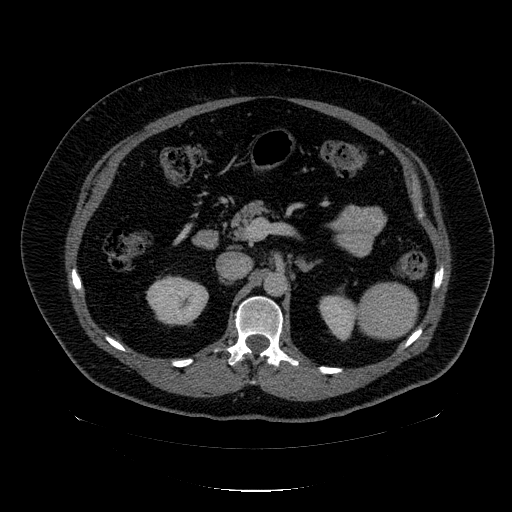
Picture 1: Axial slice of a contrast-enhanced CT, soft-tissue window (W 450, L 110).
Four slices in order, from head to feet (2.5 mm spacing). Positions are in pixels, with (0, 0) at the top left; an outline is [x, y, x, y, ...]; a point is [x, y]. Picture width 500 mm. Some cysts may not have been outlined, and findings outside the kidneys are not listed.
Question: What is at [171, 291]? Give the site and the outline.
Answer: Right kidney, 62 × 49 mm, mean 140 HU; outline [171, 276, 194, 281, 206, 289, 206, 305, 187, 325, 165, 324, 155, 318, 146, 298, 148, 288, 156, 280].
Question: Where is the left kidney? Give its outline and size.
Answer: Outline [337, 294, 355, 303, 355, 321, 349, 339, 340, 340, 330, 332, 320, 314, 318, 306, 321, 297], 49 mm in long axis, averaging 135 HU.
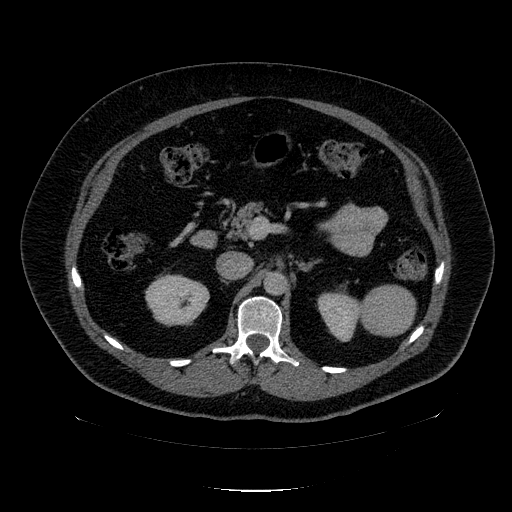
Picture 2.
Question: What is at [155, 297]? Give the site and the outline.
Answer: Right kidney, 64 × 52 mm, mean 140 HU; outline [179, 274, 206, 287, 209, 299, 193, 322, 187, 325, 167, 326, 154, 320, 145, 300, 145, 291, 158, 277].
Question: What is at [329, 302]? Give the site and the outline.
Answer: Left kidney, 54 × 41 mm, mean 135 HU; outline [341, 292, 359, 300, 359, 318, 352, 337, 348, 341, 340, 341, 329, 332, 317, 306, 317, 298, 321, 293].
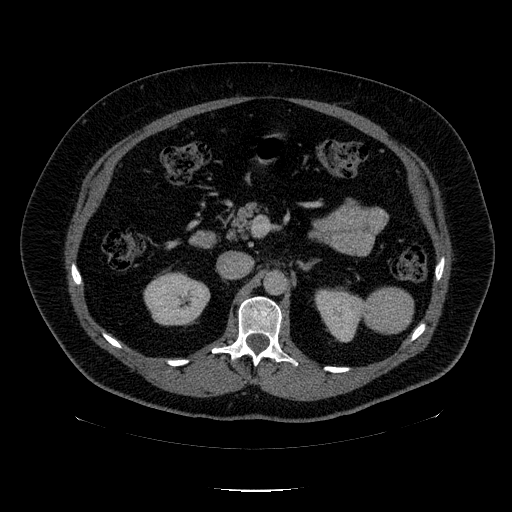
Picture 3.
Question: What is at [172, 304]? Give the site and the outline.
Answer: Right kidney, 66 × 54 mm, about 140 HU; outline [179, 271, 204, 283, 210, 292, 210, 298, 200, 315, 193, 322, 186, 325, 166, 326, 154, 322, 143, 297, 143, 292, 151, 280, 162, 274].
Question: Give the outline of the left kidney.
Answer: Outline [316, 289, 344, 290, 364, 300, 364, 312, 355, 335, 349, 342, 340, 342, 327, 329, 313, 299], 61 × 45 mm, averaging 135 HU.
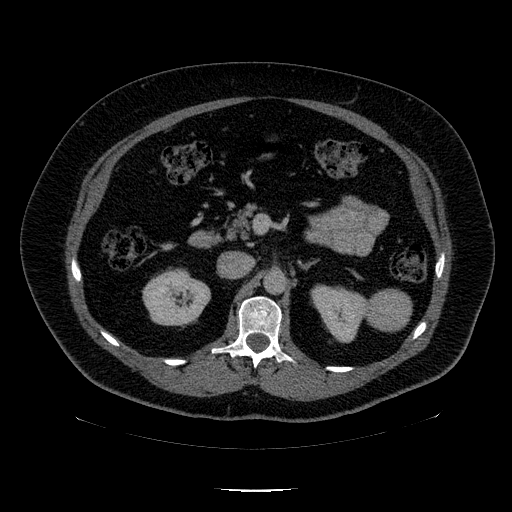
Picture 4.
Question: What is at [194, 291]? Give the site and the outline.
Answer: Right kidney, 68 mm in long axis, about 130 HU; outline [183, 268, 191, 277, 206, 284, 210, 291, 209, 301, 196, 321, 183, 326, 165, 326, 153, 322, 142, 299, 143, 288, 152, 277, 164, 271].
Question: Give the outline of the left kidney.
Answer: Outline [317, 284, 342, 287, 359, 293, 366, 299, 365, 316, 354, 339, 350, 342, 340, 342, 334, 339, 313, 306, 310, 291], 66 × 48 mm, mean 135 HU.